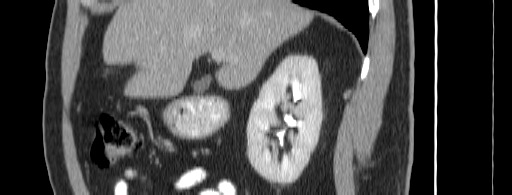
Sagittal reformat of a contrast-enhanced CT, soft-tissue window.
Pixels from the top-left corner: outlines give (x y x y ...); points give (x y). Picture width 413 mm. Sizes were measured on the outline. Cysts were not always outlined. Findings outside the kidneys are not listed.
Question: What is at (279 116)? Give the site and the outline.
Answer: Right kidney, 10.9 cm in long axis; outline (290 53 306 53 317 62 324 117 318 141 307 166 295 181 281 185 262 178 249 164 246 153 246 124 260 87 278 63).